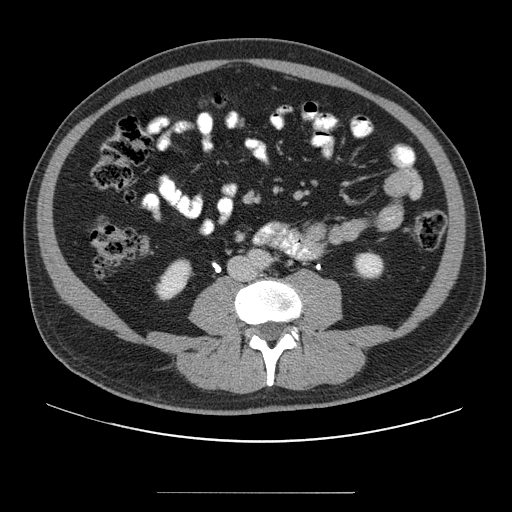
Contrast-enhanced CT, axial slice, soft-tissue window.
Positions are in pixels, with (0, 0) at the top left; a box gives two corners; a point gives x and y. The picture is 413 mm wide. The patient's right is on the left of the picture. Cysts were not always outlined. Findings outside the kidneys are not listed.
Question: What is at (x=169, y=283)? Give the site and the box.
Answer: Right kidney, 40 × 22 mm; box x1=154 y1=259 x2=192 y2=300.
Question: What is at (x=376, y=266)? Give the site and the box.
Answer: Left kidney, 26 × 23 mm; box x1=353 y1=252 x2=383 y2=279.